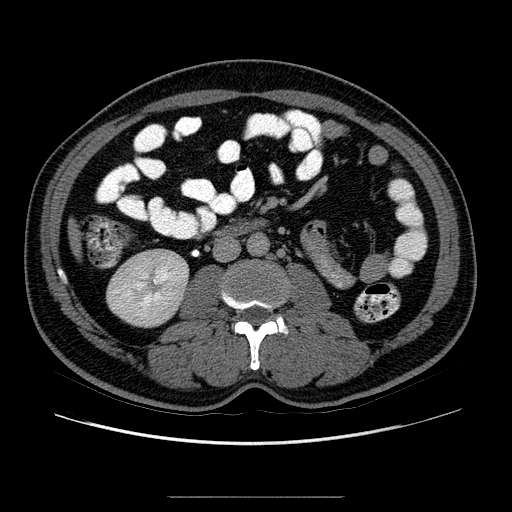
Picture 1: Axial slice of a contrast-enhanced CT (delayed phase), soft-tissue window (W 450, L 110), mean of 5 thin slices.
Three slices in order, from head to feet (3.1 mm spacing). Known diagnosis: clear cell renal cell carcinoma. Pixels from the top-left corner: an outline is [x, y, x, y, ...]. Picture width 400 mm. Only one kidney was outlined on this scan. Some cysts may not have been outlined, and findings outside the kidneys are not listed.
FINDINGS: The picture shows the right kidney, 71 mm in long axis; outline [155, 249, 177, 253, 187, 265, 188, 276, 178, 309, 172, 317, 156, 326, 143, 327, 125, 322, 109, 310, 106, 299, 109, 280, 124, 261, 139, 252].
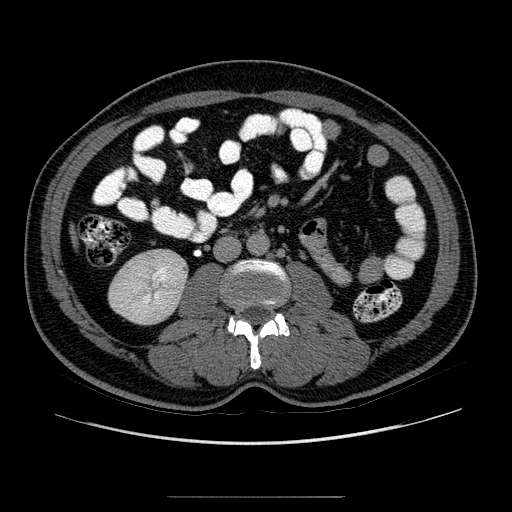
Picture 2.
FINDINGS: The picture shows the right kidney, 68 × 54 mm; outline [157, 249, 177, 253, 187, 266, 181, 269, 184, 272, 187, 270, 178, 304, 170, 316, 157, 323, 133, 323, 112, 310, 109, 304, 109, 285, 129, 259, 142, 252].
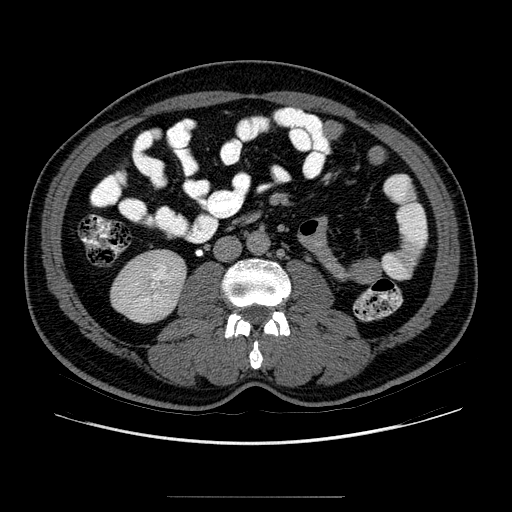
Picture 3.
FINDINGS: Right kidney: 66 × 51 mm; outline [155, 250, 174, 252, 184, 262, 186, 273, 177, 302, 167, 316, 155, 322, 140, 323, 112, 307, 110, 300, 112, 284, 132, 258].